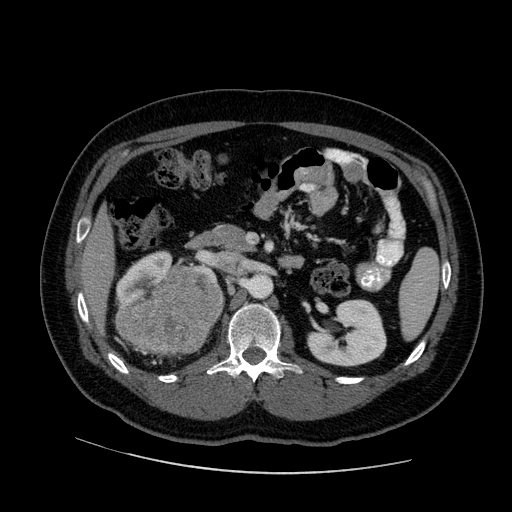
Contrast-enhanced CT, axial slice, soft-tissue window (W 450, L 110).
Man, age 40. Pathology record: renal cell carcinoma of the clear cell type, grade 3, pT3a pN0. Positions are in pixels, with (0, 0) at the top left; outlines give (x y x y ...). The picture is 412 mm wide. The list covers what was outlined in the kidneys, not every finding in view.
[{"finding": "right kidney (part 1 of 2)", "outline": "(159 250 171 253 173 263 178 260 182 262 172 266 130 301 118 305 117 281 133 262)"}, {"finding": "right kidney (part 2 of 2)", "outline": "(192 263 212 268 218 283 203 275 196 268 187 264)"}, {"finding": "region outlined for the tumor in the right kidney", "outline": "(176 264 195 268 219 284 224 296 224 305 197 351 173 356 145 353 133 348 117 333 115 317 118 306 130 301)"}, {"finding": "left kidney", "details": "64 mm in long axis, about 190 HU", "outline": "(360 299 372 303 380 317 386 338 385 348 377 358 364 363 340 365 323 362 311 352 307 339 312 332 328 333 339 344 344 344 345 336 351 328 337 318 336 309 341 303)"}]